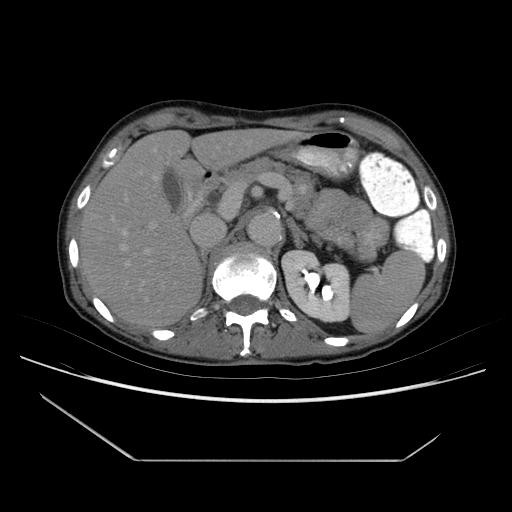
Picture 1: Contrast-enhanced CT, axial slice, soft-tissue window (W 450, L 110).
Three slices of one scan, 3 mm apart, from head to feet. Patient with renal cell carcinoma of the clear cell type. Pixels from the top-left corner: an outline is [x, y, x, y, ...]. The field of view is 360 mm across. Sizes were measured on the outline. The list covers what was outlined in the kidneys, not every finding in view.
FINDINGS: The picture shows the left kidney, 63 mm in long axis, mean 225 HU; outline [294, 250, 310, 252, 321, 266, 337, 263, 346, 267, 349, 278, 349, 310, 346, 319, 323, 321, 309, 316, 296, 305, 287, 290, 282, 258, 286, 252].
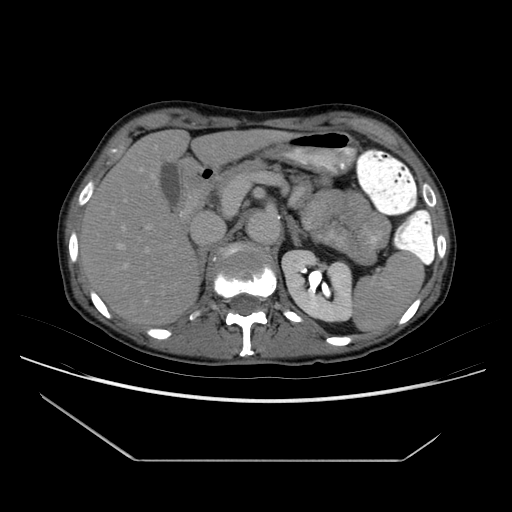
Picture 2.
FINDINGS: The left kidney is seen (64 × 45 mm, about 215 HU); outline [303, 250, 313, 253, 322, 269, 337, 261, 347, 264, 351, 276, 351, 313, 348, 319, 325, 321, 309, 316, 295, 304, 287, 288, 282, 267, 282, 258, 286, 252].
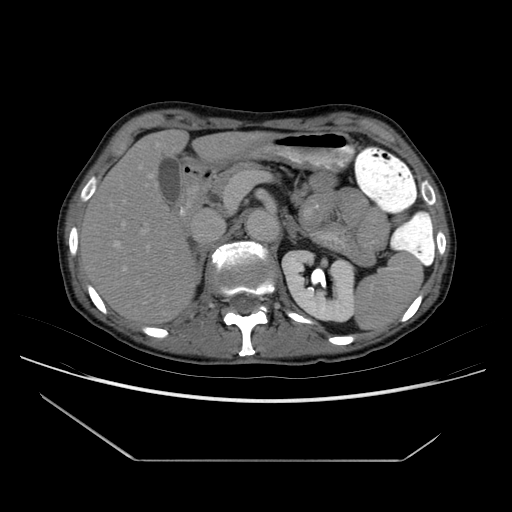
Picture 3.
FINDINGS: The left kidney is seen (64 mm in long axis, about 205 HU); outline [300, 250, 314, 254, 314, 263, 305, 266, 303, 275, 308, 278, 317, 267, 323, 269, 329, 298, 332, 295, 332, 281, 327, 269, 339, 259, 350, 263, 353, 270, 353, 310, 348, 320, 322, 320, 310, 315, 296, 303, 282, 267, 283, 257, 287, 252].